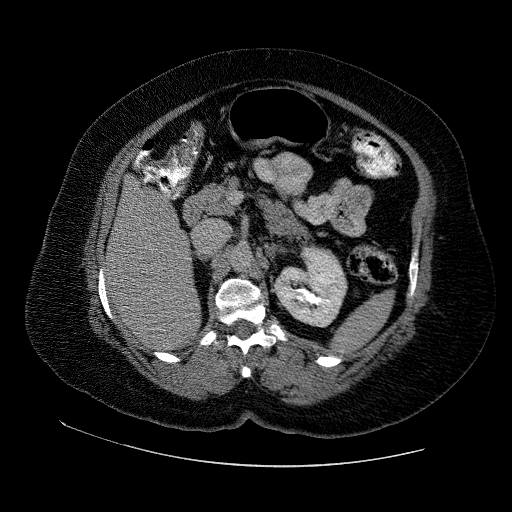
Picture 1: Axial slice of a delayed-phase CT, soft-tissue window.
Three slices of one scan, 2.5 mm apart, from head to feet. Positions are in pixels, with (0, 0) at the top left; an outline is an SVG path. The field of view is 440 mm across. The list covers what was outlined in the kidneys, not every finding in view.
FINDINGS: The picture shows the left kidney, 7.1 × 6.3 cm; outline M311 246L327 249L338 258L347 283L346 294L337 316L330 324L323 327L309 325L293 318L278 302L273 287L276 278L285 267L294 266L305 269L300 252L303 248Z.
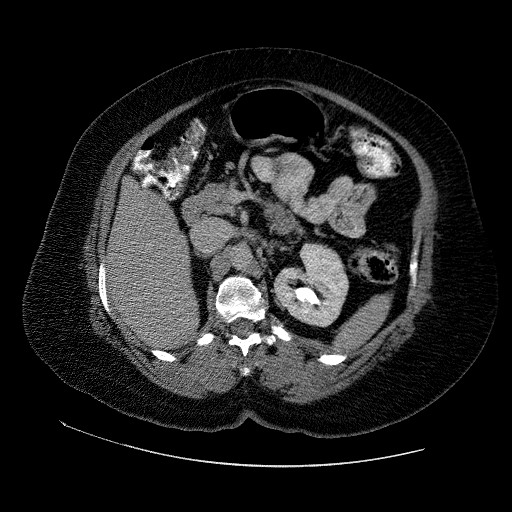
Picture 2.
FINDINGS: The picture shows the left kidney, 7.4 cm in long axis; outline M306 243L324 244L336 251L344 265L348 280L346 298L338 317L331 324L324 326L310 325L293 318L280 305L273 288L275 278L283 268L303 266L299 251Z.
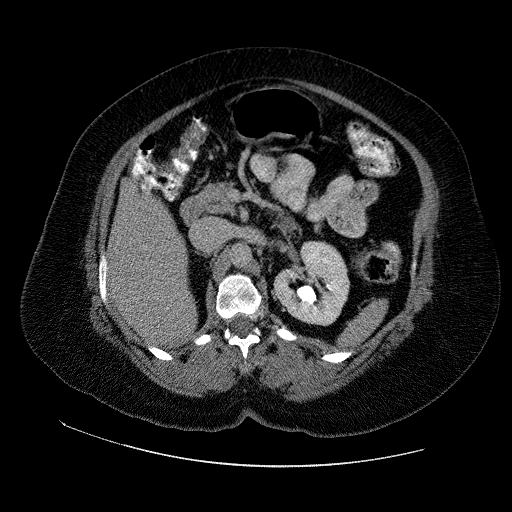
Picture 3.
FINDINGS: Left kidney: 7.5 × 6.5 cm; outline M307 241H321L332 245L339 251L346 266L349 288L346 301L339 317L328 325L309 324L292 317L281 305L273 290L274 279L278 273L289 267L293 255Z.